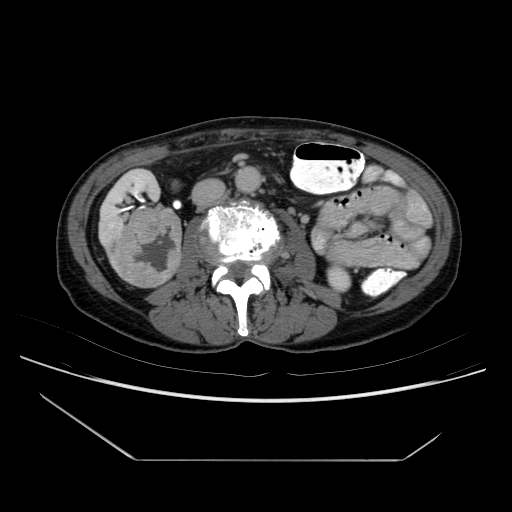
Picture 1: Axial slice of a contrast-enhanced CT, soft-tissue window.
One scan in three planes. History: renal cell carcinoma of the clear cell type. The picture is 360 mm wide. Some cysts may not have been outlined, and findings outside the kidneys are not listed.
The right kidney is seen. The picture shows a mass in the right kidney, 6.1 × 4.9 cm. The left kidney is seen (2.1 × 1.5 cm).
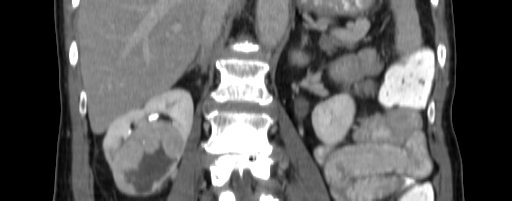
Picture 2: Contrast-enhanced CT, coronal reformat, soft-tissue window.
Right kidney. Mass in the right kidney: 6.0 × 4.3 cm. The left kidney (part 1 of 2) is seen (0.9 × 0.7 cm). Left kidney (part 2 of 2): 3.9 × 2.9 cm.
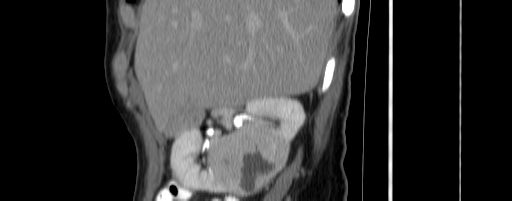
Picture 3: Contrast-enhanced CT, sagittal reformat, soft-tissue window.
The picture shows the right kidney. Mass in the right kidney: 6.0 cm in long axis.
In three dimensions the mass in the right kidney is 6.2 × 4.9 cm across and 5.5 cm from top to bottom, with a volume near 78 mL. Pathologic stage pT1b, which fits its size.